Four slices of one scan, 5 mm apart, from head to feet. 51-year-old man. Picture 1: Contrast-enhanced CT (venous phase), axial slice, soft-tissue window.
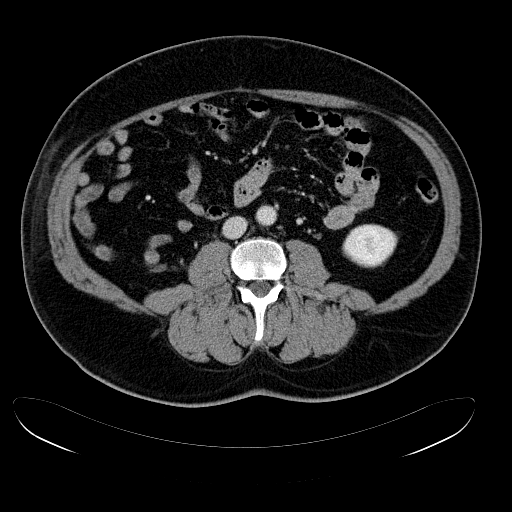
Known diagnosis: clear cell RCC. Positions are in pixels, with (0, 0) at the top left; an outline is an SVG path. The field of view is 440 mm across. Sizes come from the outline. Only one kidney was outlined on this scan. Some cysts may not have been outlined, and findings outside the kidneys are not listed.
The left kidney is seen (49 × 38 mm); outline M363 224H376L394 231L397 237L390 257L384 263L373 267L355 263L344 255L342 244L349 231Z.
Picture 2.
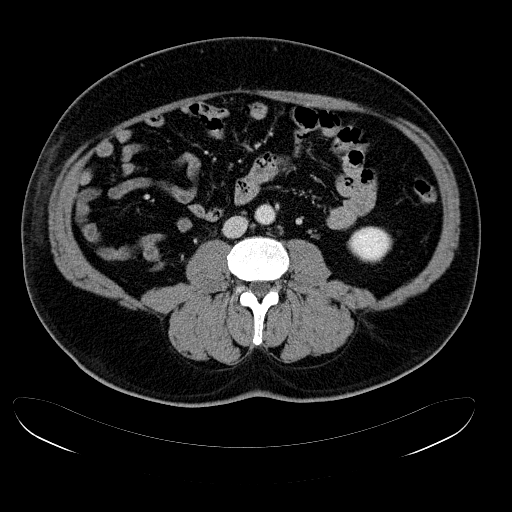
Left kidney: 40 × 32 mm; outline M367 226L383 229L392 239L390 250L379 261L372 263L360 260L347 247V241L354 230Z.
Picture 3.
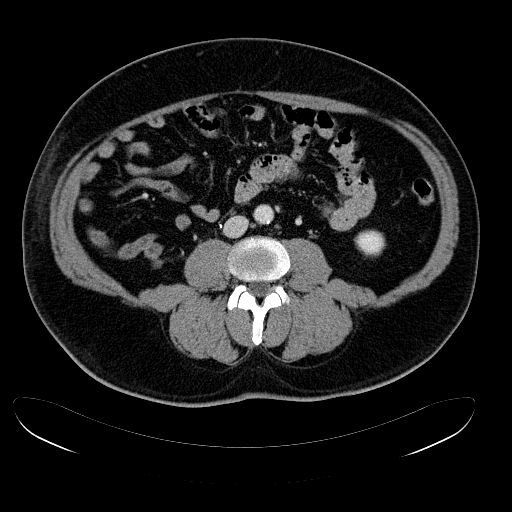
The picture shows the left kidney, 28 × 24 mm; outline M363 230H377L382 233L385 239V246L380 254L375 256H367L356 247L354 241V237Z.
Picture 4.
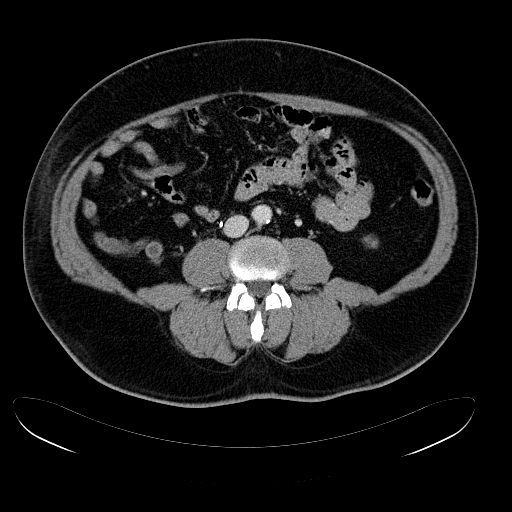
The left kidney is seen (14 mm in long axis); outline M369 236L375 238L377 241L376 247L367 246L363 241V238Z.